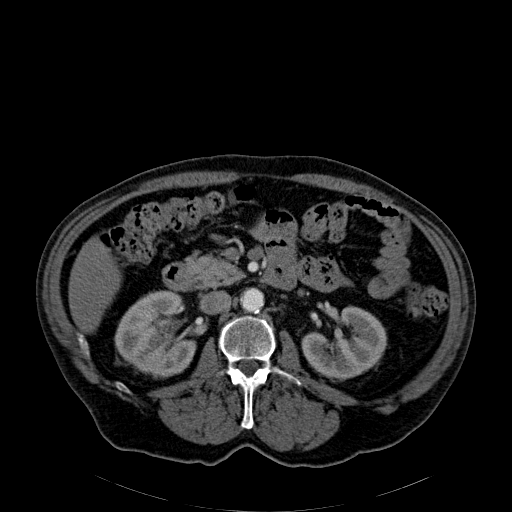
Picture 1: Arterial-phase CT, axial slice, soft-tissue window (W 400, L 90).
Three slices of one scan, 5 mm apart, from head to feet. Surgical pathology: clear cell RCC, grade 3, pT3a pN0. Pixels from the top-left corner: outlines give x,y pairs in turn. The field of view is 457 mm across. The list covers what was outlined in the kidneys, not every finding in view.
- Right kidney: 7.8 × 7.4 cm, averaging 75 HU; outline (156,291,169,291,181,297,184,309,175,317,186,318,186,321,177,329,175,335,181,334,189,326,192,335,186,338,195,340,196,343,189,365,181,372,164,377,145,373,124,360,114,340,124,313,139,298)
- Edge of the right renal mass: 1.5 × 0.7 cm; outline (157,335,163,340,166,340,163,343,150,340,152,337)
- Left kidney: 7.7 × 6.0 cm, about 65 HU; outline (347,307,360,308,377,318,385,331,386,344,380,358,358,375,343,379,325,376,315,370,303,355,303,337,317,332,332,341,335,338,336,324,333,318)
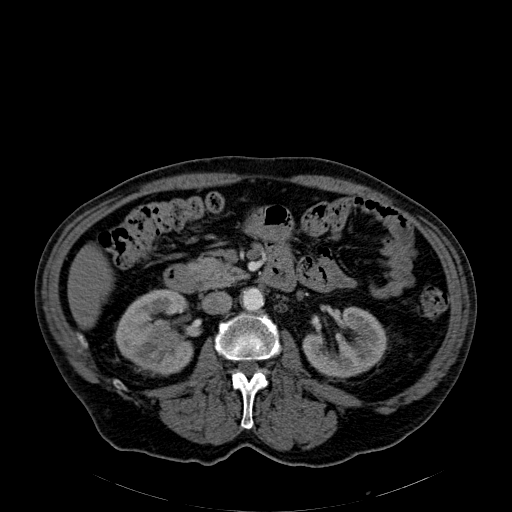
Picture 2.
- Right kidney: about 75 HU; outline (157,289,167,289,181,294,188,305,187,311,181,313,187,313,189,316,185,323,188,325,189,333,185,339,192,344,192,356,181,370,166,375,144,370,121,354,115,340,119,320,129,305,145,293)
- Right renal mass: 3.6 × 3.1 cm, mean 50 HU; outline (165,322,171,329,176,331,178,343,170,354,157,360,144,354,140,350,140,346,144,341,145,329,150,325)
- Left kidney: 7.6 × 6.0 cm, averaging 70 HU; outline (351,307,370,313,381,324,386,337,386,347,376,364,367,370,344,377,326,375,311,365,303,350,303,341,306,335,319,330,328,349,330,349,332,344,337,353,339,347,335,331,340,328,335,321,335,315)
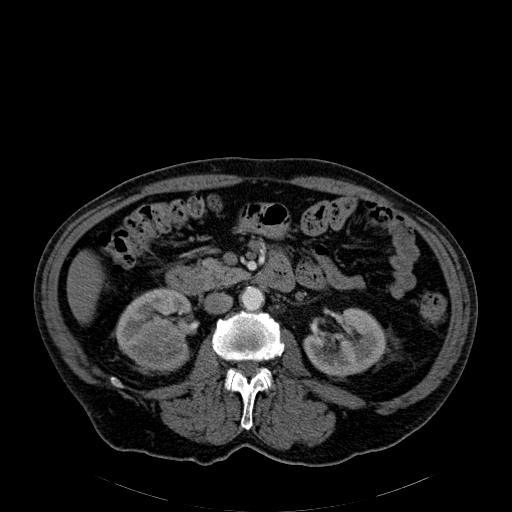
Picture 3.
- Right kidney: mean 75 HU; outline (162,287,181,293,191,306,191,318,185,338,189,357,176,370,148,370,137,365,119,349,115,334,119,318,129,303,143,293)
- Right renal mass: 4.8 × 4.3 cm, averaging 55 HU; outline (155,319,165,319,176,327,181,336,181,349,173,360,161,367,152,368,141,365,130,349,135,343,136,335,142,324)
- Left kidney: 7.4 × 5.9 cm; outline (347,308,358,308,370,314,380,325,385,338,385,347,376,362,365,370,345,376,329,375,313,365,303,348,303,340,318,328,331,334,340,330,344,332,335,316)